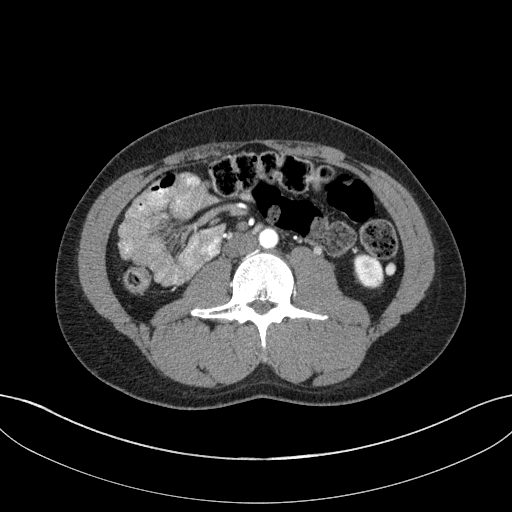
Picture 1: Contrast-enhanced CT (arterial phase), axial slice, soft-tissue window (W 400, L 40).
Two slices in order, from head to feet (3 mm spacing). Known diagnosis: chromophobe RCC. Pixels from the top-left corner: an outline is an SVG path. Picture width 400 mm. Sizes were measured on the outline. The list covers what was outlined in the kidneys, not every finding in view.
Left kidney: 30 × 22 mm, averaging 180 HU; outline M358 254H367L375 257L380 262L383 271V278L378 286L367 287L357 279L354 273L353 261Z.
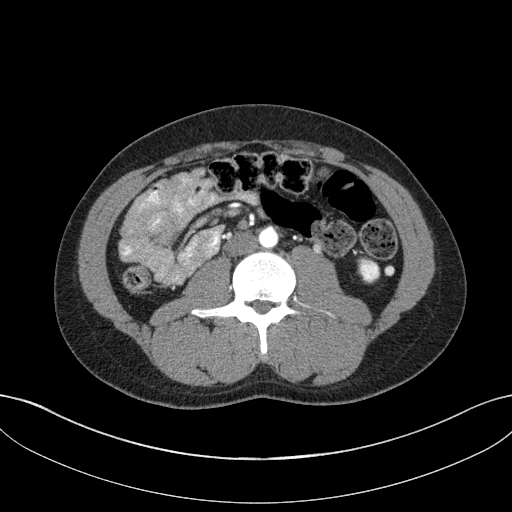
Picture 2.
The left kidney is seen (21 × 17 mm, averaging 175 HU); outline M361 258L371 259L378 266L379 275L372 282H366L363 280L358 272V261Z.